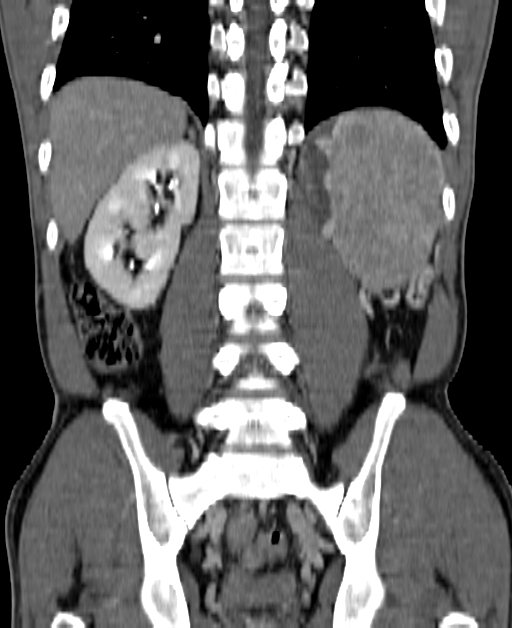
Contrast-enhanced CT, coronal reformat, soft-tissue window.
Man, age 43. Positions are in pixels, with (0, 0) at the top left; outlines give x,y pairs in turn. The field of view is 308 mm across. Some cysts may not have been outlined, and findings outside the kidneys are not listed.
- Right kidney: 108 × 58 mm; outline (188,140,196,146,200,156,200,182,192,222,182,231,175,262,160,298,150,308,125,308,93,283,85,267,83,241,88,221,98,200,137,156,156,145)
- Edge of the region outlined for the mass in the left kidney: outline (352,110,395,110,414,121,440,151,444,175,438,195,441,221,428,255,427,271,400,288,385,288,376,293,371,292,345,268,329,236,328,195,323,186,327,160,319,146,338,116)